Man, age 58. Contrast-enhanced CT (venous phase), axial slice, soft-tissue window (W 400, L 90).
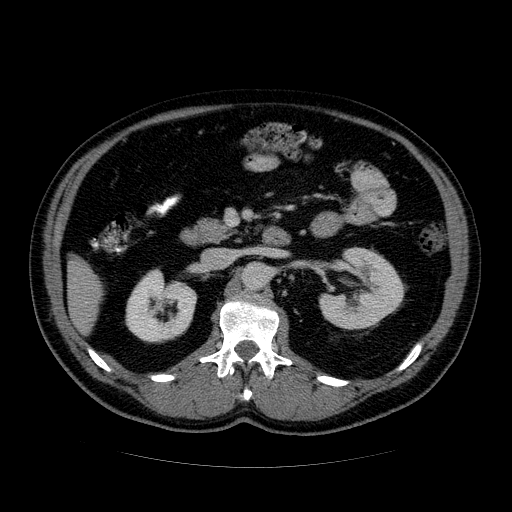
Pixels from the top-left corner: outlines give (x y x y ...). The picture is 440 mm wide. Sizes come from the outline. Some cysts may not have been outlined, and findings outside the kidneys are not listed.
The picture shows the right kidney, 66 × 63 mm; outline (156 268 161 270 165 283 179 281 188 285 196 295 193 317 187 329 174 339 158 343 137 338 125 322 127 299 134 286 147 271). The left kidney is seen (76 × 71 mm); outline (354 246 375 251 386 258 401 278 405 291 401 305 377 324 365 328 346 329 333 325 324 318 319 308 319 296 326 291 326 280 335 287 331 292 333 295 344 293 348 297 351 292 359 288 358 285 348 286 338 279 346 276 358 283 359 278 346 270 333 269 341 257 342 251).